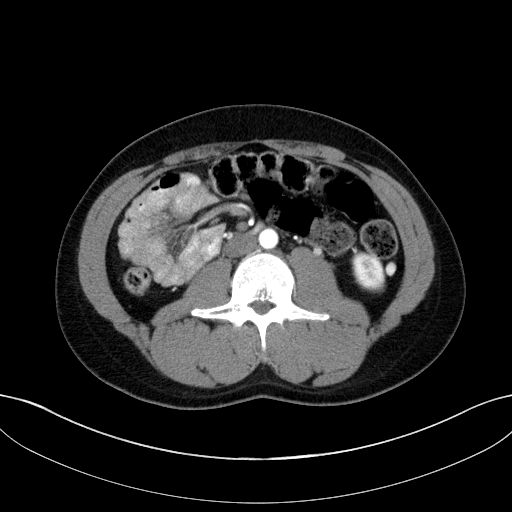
Contrast-enhanced CT (arterial phase), axial slice, soft-tissue window.
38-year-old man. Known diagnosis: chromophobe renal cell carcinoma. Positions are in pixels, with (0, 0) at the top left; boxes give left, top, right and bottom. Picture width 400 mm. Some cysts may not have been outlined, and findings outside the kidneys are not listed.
- Left kidney: 3.8 × 2.6 cm; <box>350 252 385 292</box>